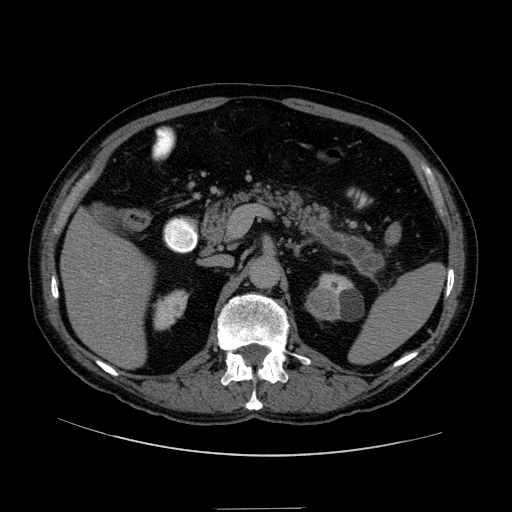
TECHNIQUE: Axial slice of a contrast-enhanced CT, soft-tissue window.
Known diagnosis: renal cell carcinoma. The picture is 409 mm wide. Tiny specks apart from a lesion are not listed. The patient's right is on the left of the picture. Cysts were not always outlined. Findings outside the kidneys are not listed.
FINDINGS:
1. Right kidney: 41 × 24 mm.
2. Left renal mass: 48 × 27 mm.
3. The picture shows the left kidney, 30 × 15 mm.